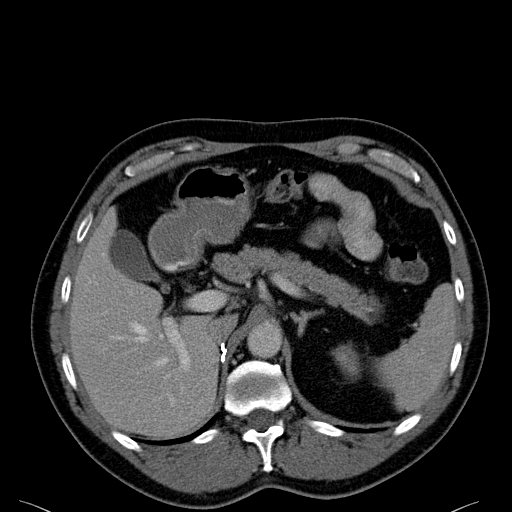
Picture 1: Axial slice of a contrast-enhanced CT (venous phase), soft-tissue window (W 450, L 110).
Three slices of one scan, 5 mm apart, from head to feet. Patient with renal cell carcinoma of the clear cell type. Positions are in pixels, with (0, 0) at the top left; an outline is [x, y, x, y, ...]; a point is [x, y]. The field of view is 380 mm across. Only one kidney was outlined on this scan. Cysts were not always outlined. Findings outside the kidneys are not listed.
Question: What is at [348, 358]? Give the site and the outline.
Answer: Left kidney, 29 mm in long axis, mean 50 HU; outline [349, 343, 352, 344, 359, 356, 360, 374, 359, 377, 355, 380, 346, 378, 338, 365, 335, 364, 331, 354, 331, 350, 340, 345].
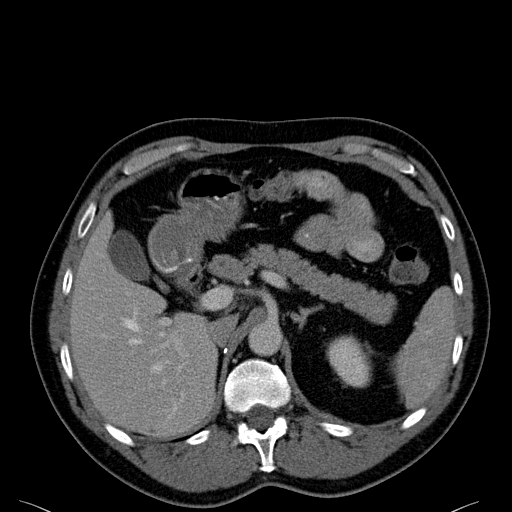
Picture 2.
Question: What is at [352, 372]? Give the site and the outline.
Answer: Left kidney, 43 mm in long axis, mean 140 HU; outline [341, 335, 352, 335, 363, 345, 371, 366, 371, 377, 367, 386, 348, 385, 333, 370, 326, 356, 327, 345].
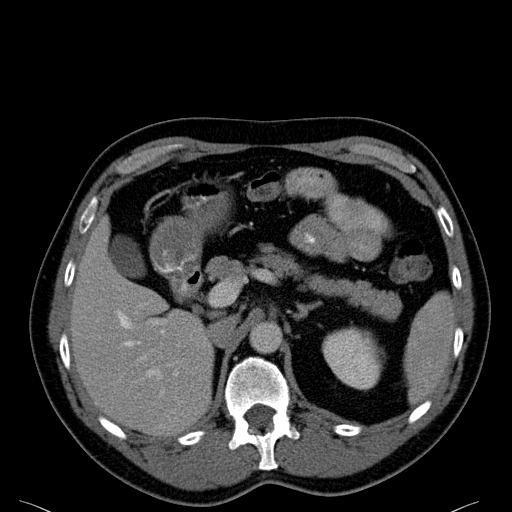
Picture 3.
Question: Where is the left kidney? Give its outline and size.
Answer: Outline [350, 326, 372, 332, 381, 349, 380, 376, 375, 386, 365, 390, 359, 389, 335, 377, 321, 350, 327, 333], 52 × 42 mm, averaging 150 HU.